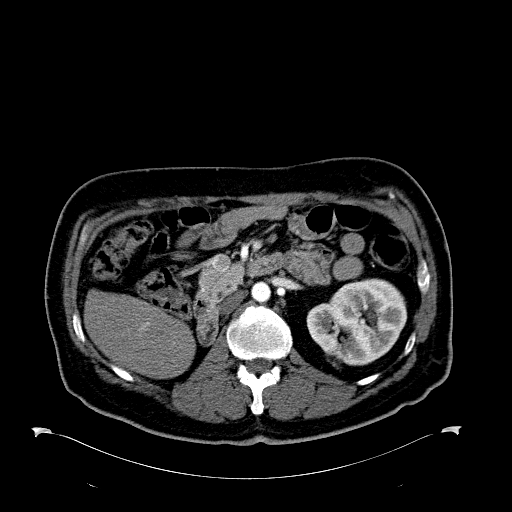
Picture 1: Arterial-phase CT, axial slice, soft-tissue window (W 300, L 70).
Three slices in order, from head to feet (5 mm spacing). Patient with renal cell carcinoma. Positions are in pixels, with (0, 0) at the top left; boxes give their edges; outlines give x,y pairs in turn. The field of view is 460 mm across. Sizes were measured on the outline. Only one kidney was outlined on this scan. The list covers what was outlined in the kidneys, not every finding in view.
- Left kidney: 92 × 74 mm; outline (367,279,387,281,400,292,406,309,405,323,389,350,362,365,349,365,326,354,312,339,307,328,308,311,328,301,337,289,348,283)
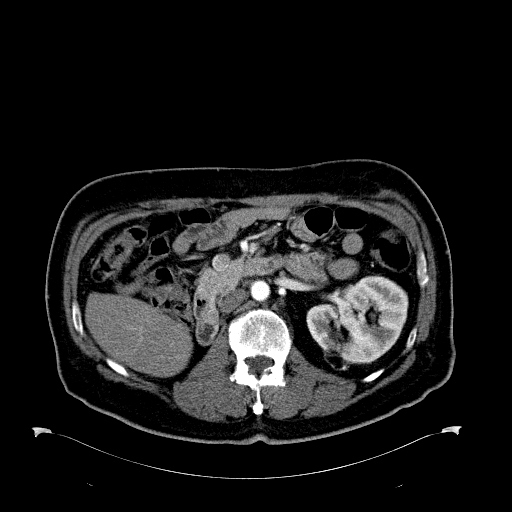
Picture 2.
| Finding | Details | Position |
|---|---|---|
| Region outlined as a mass in the upper pole of the left kidney | – | box (left=324, top=349, right=331, bottom=356) |
| Left kidney | 95 mm in long axis | outline (366,276,385,277,401,286,407,296,406,320,396,342,382,356,363,363,345,361,330,348,323,351,308,329,307,311,312,306,329,302,327,298,331,293) |
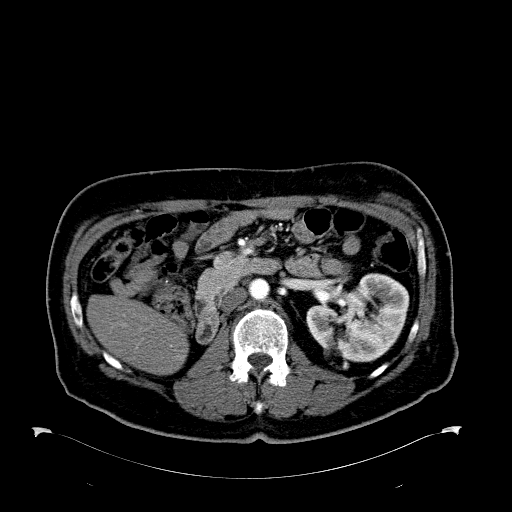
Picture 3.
| Finding | Details | Position |
|---|---|---|
| Region outlined as a mass in the upper pole of the left kidney | – | outline (327,348,336,348,341,353,341,355,340,355,335,354,334,353,335,351,333,350,329,356,326,356,324,354,324,350) |
| Left kidney | 96 mm in long axis | outline (367,274,389,276,406,288,408,296,404,323,391,347,370,361,347,360,336,347,323,349,311,335,306,324,306,312,311,306,327,300,342,290,352,290) |